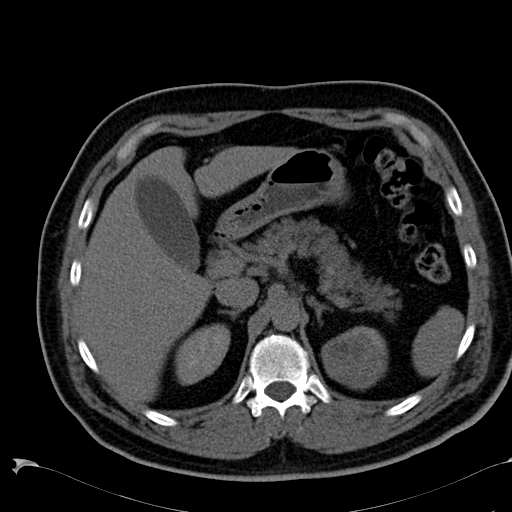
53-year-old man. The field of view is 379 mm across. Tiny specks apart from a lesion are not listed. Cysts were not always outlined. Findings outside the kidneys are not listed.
The right kidney is seen (55 mm in long axis, about 75 HU). Tumor in the upper pole of the left kidney: 51 × 44 mm, about 40 HU. The left kidney is seen (averaging 60 HU).
The tumor in the upper pole of the left kidney proved to be chromophobe RCC.
Delayed-phase CT, axial slice, soft-tissue window (W 450, L 110).